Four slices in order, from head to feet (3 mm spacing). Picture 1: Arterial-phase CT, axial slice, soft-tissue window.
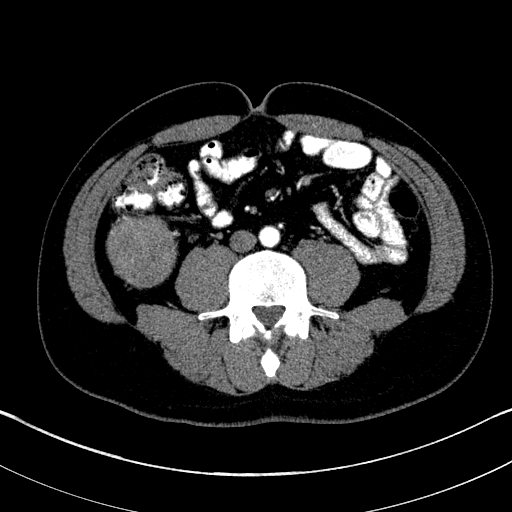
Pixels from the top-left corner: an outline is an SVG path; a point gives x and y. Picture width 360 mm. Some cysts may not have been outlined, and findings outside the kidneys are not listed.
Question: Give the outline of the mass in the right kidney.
Answer: Outline M123 215H154L165 223L174 238L176 254L171 271L162 282L153 286L136 287L126 282L114 271L107 251V240L112 225Z, 5.5 cm in long axis.
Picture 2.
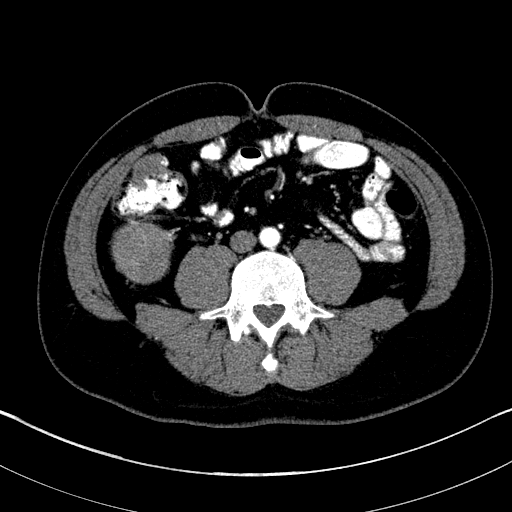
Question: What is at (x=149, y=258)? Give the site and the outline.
Answer: Edge of the mass in the right kidney, 4.7 × 4.3 cm; outline M131 220L154 224L167 231L172 239L169 267L160 278L149 283L132 281L116 269L113 258L114 234Z.
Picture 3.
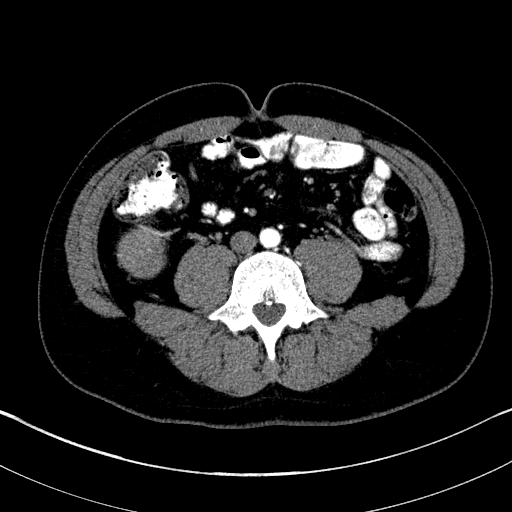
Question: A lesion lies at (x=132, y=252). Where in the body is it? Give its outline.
Answer: Edge of the mass in the right kidney, 3.8 cm in long axis; outline M139 225L159 230L164 240V263L159 272L149 277L130 274L118 266L116 255L120 239Z.
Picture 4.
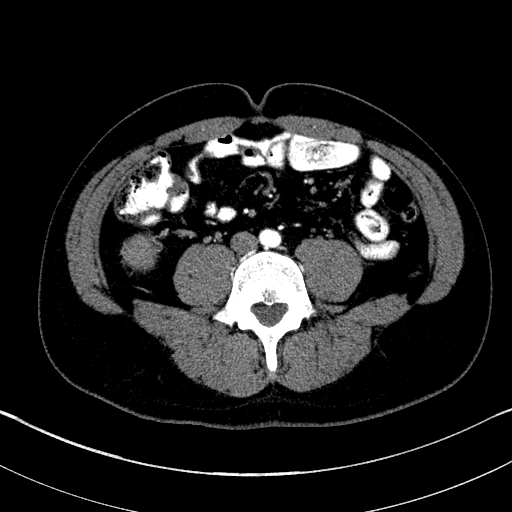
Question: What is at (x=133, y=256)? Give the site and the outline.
Answer: Outer part of the mass in the right kidney, 3.0 cm in long axis; outline M135 235L153 237L161 244L153 266L145 270L132 269L128 264L122 262L123 256L120 254V250L124 243Z.
Pathology of the mass in the right kidney: chromophobe renal cell carcinoma.